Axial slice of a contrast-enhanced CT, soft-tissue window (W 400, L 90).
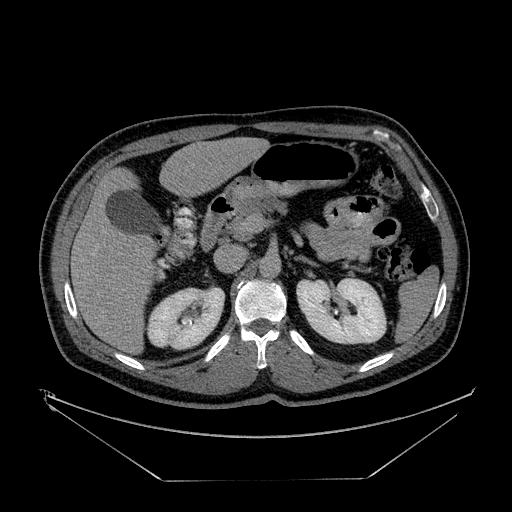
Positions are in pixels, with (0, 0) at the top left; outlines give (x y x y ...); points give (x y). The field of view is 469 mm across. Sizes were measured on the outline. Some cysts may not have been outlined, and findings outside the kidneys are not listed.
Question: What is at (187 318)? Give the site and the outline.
Answer: Right kidney, 82 × 54 mm; outline (214 286 223 290 223 310 219 321 212 332 198 345 184 350 176 350 169 346 161 347 153 345 147 335 149 315 166 296 187 287 204 289).
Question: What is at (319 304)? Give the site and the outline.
Answer: Left kidney, 93 mm in long axis; outline (305 278 320 279 335 285 343 278 363 280 377 292 386 318 386 331 377 341 343 344 328 340 310 327 296 297 297 283).